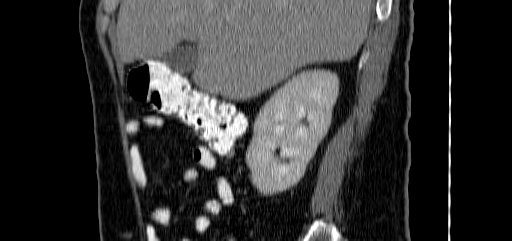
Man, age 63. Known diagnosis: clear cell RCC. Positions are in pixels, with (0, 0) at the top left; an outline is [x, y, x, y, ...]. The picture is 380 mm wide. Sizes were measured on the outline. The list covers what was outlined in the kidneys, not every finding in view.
The picture shows the right kidney, 10.6 × 5.1 cm, mean 160 HU; outline [305, 69, 332, 71, 339, 79, 338, 96, 326, 133, 307, 164, 303, 175, 291, 187, 272, 195, 263, 195, 251, 179, 246, 160, 257, 114, 272, 93, 293, 75].
Delayed-phase CT, sagittal reformat, soft-tissue window (W 450, L 110).